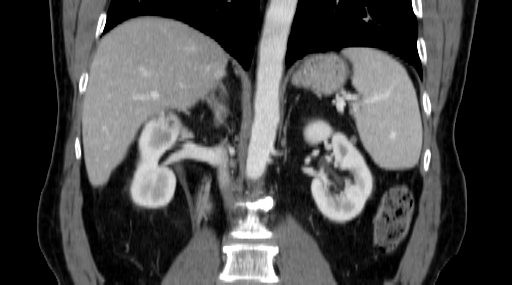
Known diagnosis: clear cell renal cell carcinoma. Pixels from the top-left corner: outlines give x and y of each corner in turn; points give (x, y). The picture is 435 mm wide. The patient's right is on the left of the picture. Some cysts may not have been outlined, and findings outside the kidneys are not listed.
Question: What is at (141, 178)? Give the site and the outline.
Answer: Right kidney, 7.8 cm in long axis; <outline>148 123 159 129 184 127 189 132 187 140 181 140 167 150 159 159 159 163 173 170 176 180 173 195 167 204 160 208 144 208 135 204 130 193 132 176 139 157 140 132</outline>.
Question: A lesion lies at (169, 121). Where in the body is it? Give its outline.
Answer: Edge of the tumor in the right kidney, 3.0 cm in long axis; <outline>162 109 169 109 178 115 181 120 182 127 158 128 155 125 151 125 148 121 155 112</outline>.
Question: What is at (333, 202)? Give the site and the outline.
Answer: Left kidney; <outline>319 118 324 120 335 131 342 132 363 156 371 173 372 189 357 216 346 222 335 222 321 213 313 198 311 186 314 171 322 168 328 178 340 191 350 182 351 175 348 170 340 169 336 163 329 141 322 140 314 146 305 140 304 127 311 120</outline>.
Coronal reformat of a contrast-enhanced CT, soft-tissue window (W 400, L 90).